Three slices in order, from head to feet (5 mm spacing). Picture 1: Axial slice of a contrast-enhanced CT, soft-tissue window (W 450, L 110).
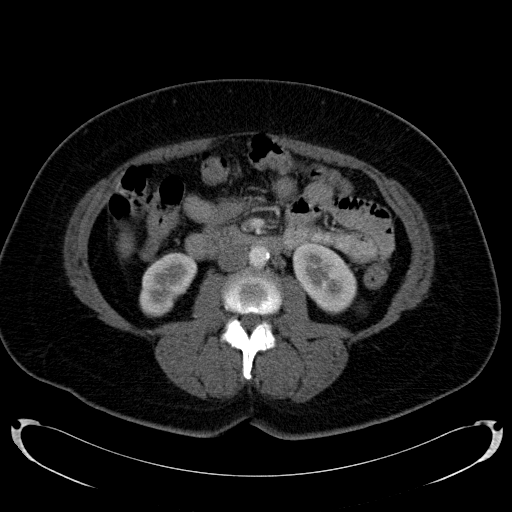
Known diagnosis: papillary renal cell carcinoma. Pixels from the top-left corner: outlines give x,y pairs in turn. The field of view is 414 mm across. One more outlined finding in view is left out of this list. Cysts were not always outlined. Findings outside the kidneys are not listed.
The right kidney is seen (5.9 × 3.7 cm); outline (184,253,196,262,197,267,196,274,185,292,174,301,172,309,166,313,150,316,143,313,139,304,142,276,148,266,165,254). The left kidney is seen (6.4 × 4.1 cm); outline (301,244,322,245,337,252,349,265,356,280,356,293,351,304,344,311,327,313,301,286,294,273,292,259,294,251).
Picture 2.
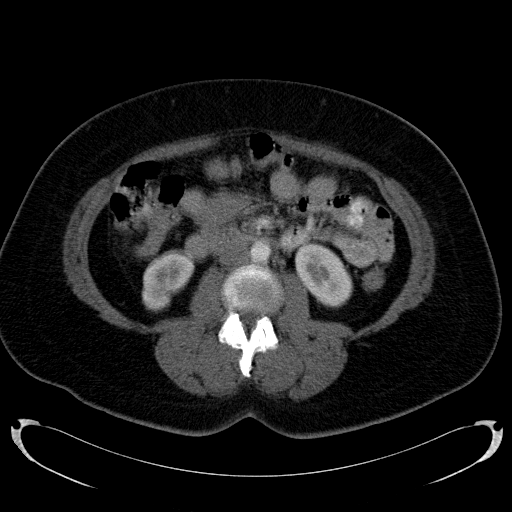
Right kidney: 5.4 × 3.5 cm; outline (170,251,181,253,194,263,194,271,185,287,173,295,170,304,157,312,147,310,141,294,143,275,148,264). The left kidney is seen (5.9 × 3.7 cm); outline (319,244,339,257,352,282,351,296,345,304,337,308,327,307,316,301,303,285,295,268,295,254,300,246).
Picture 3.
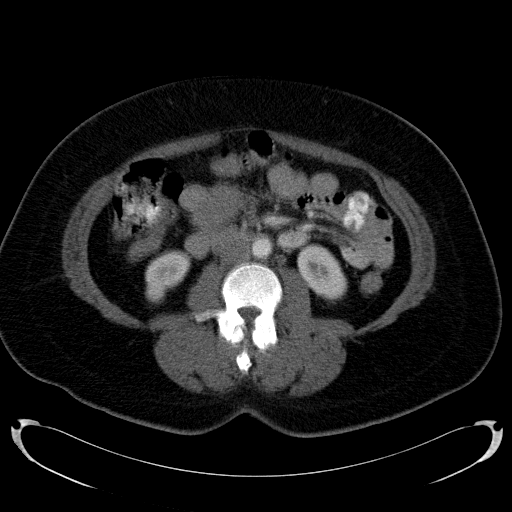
The right kidney is seen (5.0 × 3.0 cm); outline (172,250,182,251,188,256,190,262,189,269,183,280,168,290,163,301,159,303,152,303,147,301,145,295,145,273,148,264,162,253). The left kidney is seen (5.2 × 3.2 cm); outline (313,244,319,245,329,250,339,262,347,281,345,294,340,300,325,300,308,287,297,264,297,257,302,248).